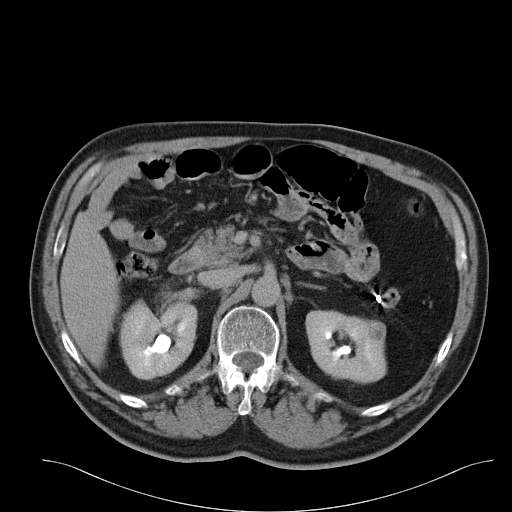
TECHNIQUE: Axial slice of a contrast-enhanced CT (delayed phase), soft-tissue window.
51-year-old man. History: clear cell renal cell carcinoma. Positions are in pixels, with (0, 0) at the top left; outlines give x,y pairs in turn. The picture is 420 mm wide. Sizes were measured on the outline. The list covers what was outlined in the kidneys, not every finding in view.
FINDINGS:
1. Right kidney: 7.7 × 6.3 cm; outline (172,295,189,301,197,310,197,325,192,349,185,360,175,370,162,376,150,379,134,377,123,359,119,343,123,314,139,299,143,299,154,313,163,298).
2. The left kidney is seen (8.2 × 5.7 cm); outline (315,310,332,310,371,320,367,324,368,338,374,341,384,338,386,373,381,378,366,383,333,378,326,374,312,357,304,323,306,314).